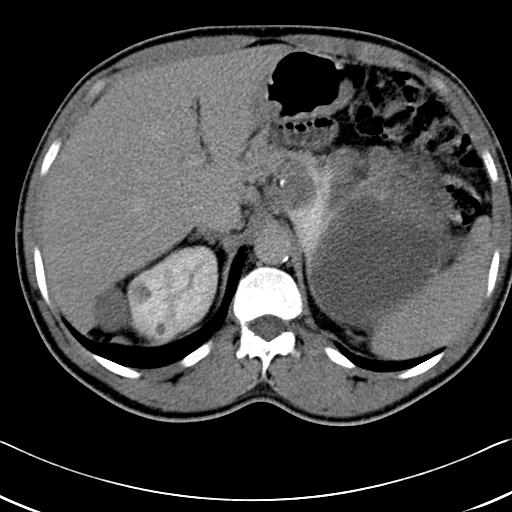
Picture 1: Contrast-enhanced CT (delayed phase), axial slice, soft-tissue window (W 300, L 70).
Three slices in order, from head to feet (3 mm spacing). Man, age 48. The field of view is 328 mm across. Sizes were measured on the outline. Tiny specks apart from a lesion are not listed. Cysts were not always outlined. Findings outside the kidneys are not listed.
| Finding | Details |
|---|---|
| Right kidney | 72 × 50 mm, averaging 120 HU |
| Left kidney | about 120 HU |
| Tumor in the left kidney | 126 mm in long axis, averaging 35 HU |
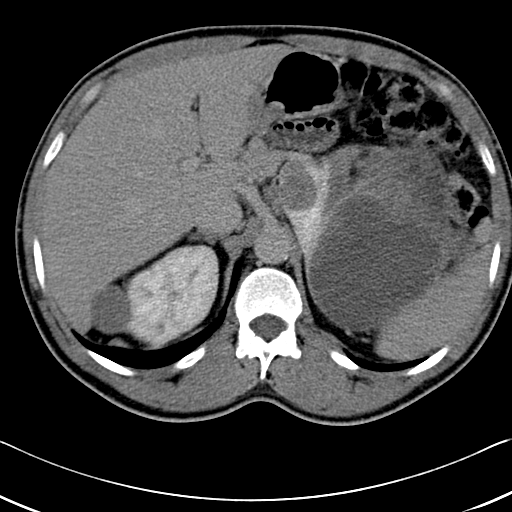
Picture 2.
| Finding | Details |
|---|---|
| Right kidney | 77 mm in long axis, averaging 120 HU |
| Left kidney (part 1 of 3) | averaging 125 HU |
| Left kidney (part 2 of 3) | – |
| Left kidney (part 3 of 3) | 9 × 3 mm |
| Tumor in the left kidney | 130 mm in long axis, averaging 35 HU |
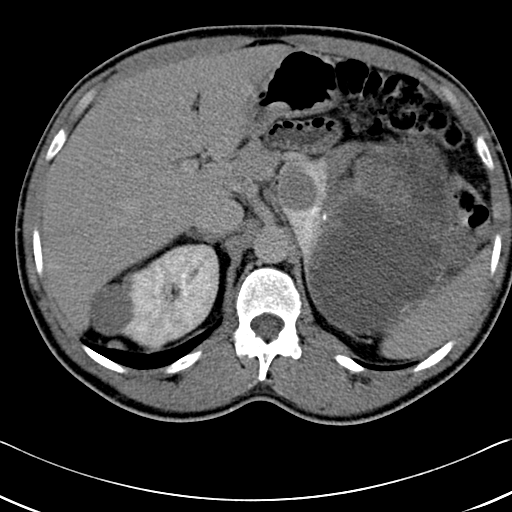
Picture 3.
| Finding | Details |
|---|---|
| Right kidney | 80 mm in long axis, about 120 HU |
| Left kidney (part 1 of 2) | mean 120 HU |
| Left kidney (part 2 of 2) | – |
| Tumor in the left kidney | 135 × 134 mm, about 35 HU |
The tumor in the left kidney proved to be papillary renal cell carcinoma.